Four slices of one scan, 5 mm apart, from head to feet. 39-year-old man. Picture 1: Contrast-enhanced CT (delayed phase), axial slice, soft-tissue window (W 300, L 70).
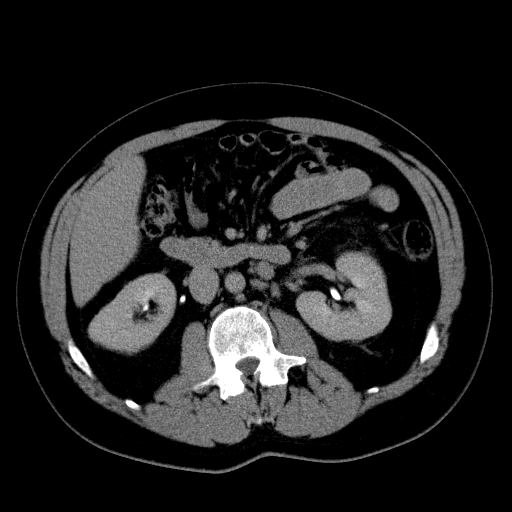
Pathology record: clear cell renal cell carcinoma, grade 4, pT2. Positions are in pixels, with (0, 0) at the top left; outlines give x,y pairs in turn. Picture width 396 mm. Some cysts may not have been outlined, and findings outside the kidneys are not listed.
- Right kidney: 78 × 47 mm; outline (161,272,173,283,176,298,174,314,149,346,129,354,106,348,89,338,87,330,93,317,128,282,146,273)
- Left kidney: 76 mm in long axis; outline (345,251,364,251,376,259,385,275,392,308,391,318,382,332,357,341,337,341,320,335,304,322,296,307,296,300,303,291,317,290,331,299,329,288,331,286,336,287,337,284,322,274,329,267,335,268,336,257)
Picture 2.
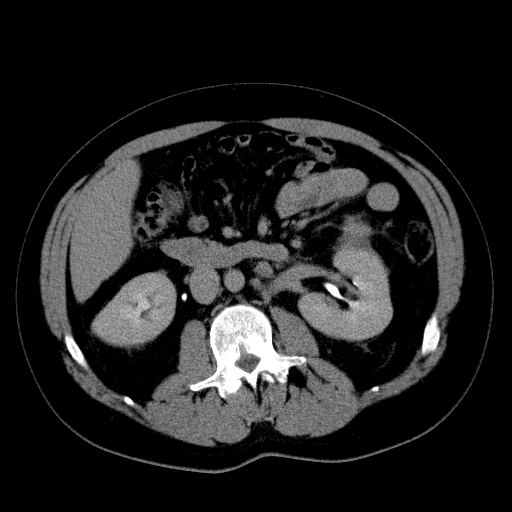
- Right kidney: 74 mm in long axis; outline (145,272,164,272,175,286,175,312,171,322,153,339,142,345,112,345,91,332,95,315,124,283)
- Left kidney: 77 mm in long axis; outline (372,249,388,271,393,313,388,326,378,335,361,340,332,337,311,327,298,307,301,294,307,289,328,294,323,286,326,279,321,275,325,270,335,270,333,265,334,254,341,257)
- Outer part of the left renal mass: 36 mm in long axis; outline (359,214,363,220,367,222,372,231,368,238,370,248,364,251,346,255,337,255,335,253,335,247,338,238,342,234,341,226,345,217,347,215)
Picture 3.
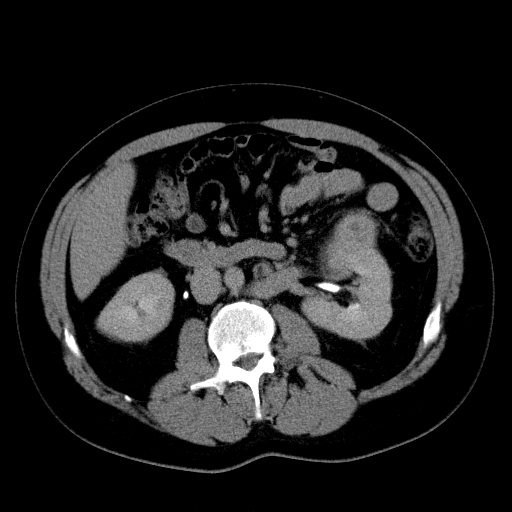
- Right kidney: 69 mm in long axis; outline (157,270,166,273,174,287,175,299,171,319,164,329,143,342,117,341,98,332,95,323,97,317,123,283,145,272)
- Left kidney: 77 mm in long axis; outline (377,249,390,269,392,281,390,301,392,316,379,334,355,340,336,335,309,322,302,312,301,305,308,288,323,280,320,272,338,277,345,275,371,250)
- Outer part of the left renal mass: 59 mm in long axis; outline (366,209,376,223,375,248,345,275,338,276,322,271,319,258,320,247,330,236,336,222,350,210)
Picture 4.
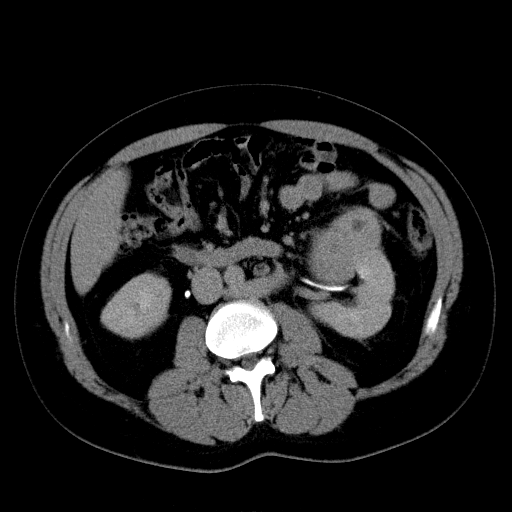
- Right kidney: 62 mm in long axis; outline (144,272,153,272,167,278,172,291,168,315,156,330,139,338,128,338,113,333,102,324,100,317,102,308,113,293,131,278)
- Left renal mass: 71 × 48 mm; outline (360,206,376,211,381,227,381,249,367,265,343,283,331,283,312,278,307,263,311,229,327,227,345,208)
- Left kidney: outline (382,250,394,272,395,290,391,315,380,331,357,339,339,334,309,315,307,307,310,291,315,289,310,285,310,279,331,284,348,281,356,286,358,277,353,277,355,272)